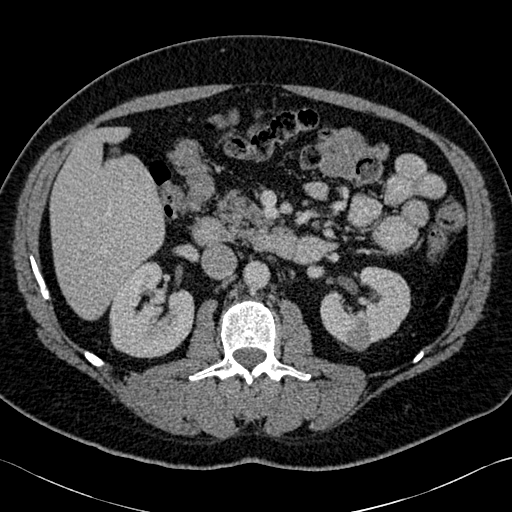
Picture 1: Axial slice of a contrast-enhanced CT, soft-tissue window.
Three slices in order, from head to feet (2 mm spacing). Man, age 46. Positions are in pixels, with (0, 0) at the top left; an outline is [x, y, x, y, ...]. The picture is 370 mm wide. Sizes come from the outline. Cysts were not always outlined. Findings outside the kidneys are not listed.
| Finding | Details | Position |
|---|---|---|
| Right kidney | 70 × 60 mm | outline [154, 263, 159, 265, 162, 274, 157, 287, 165, 288, 167, 298, 172, 292, 180, 290, 191, 294, 193, 301, 193, 318, 189, 332, 173, 350, 159, 356, 138, 357, 122, 352, 113, 345, 110, 330, 110, 312, 118, 287, 140, 266] |
| Tumor in the middle part of the left kidney | 22 mm in long axis | outline [363, 321, 368, 325, 371, 339, 365, 349, 359, 351, 348, 345, 346, 335, 347, 330, 356, 322] |
| Left kidney | – | outline [377, 267, 399, 274, 409, 288, 410, 305, 399, 327, 388, 336, 370, 343, 372, 334, 364, 320, 356, 322, 347, 330, 347, 344, 326, 330, 320, 311, 326, 295, 331, 292, 337, 293, 344, 305, 355, 312, 377, 299, 371, 288, 360, 280, 363, 268] |
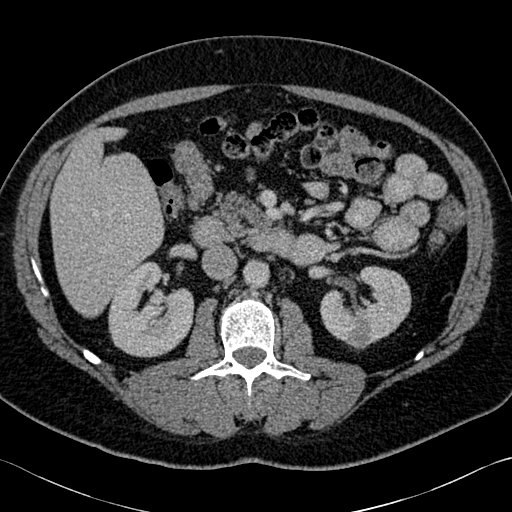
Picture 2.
| Finding | Details | Position |
|---|---|---|
| Right kidney | 69 × 60 mm | outline [145, 263, 155, 263, 159, 267, 162, 277, 155, 287, 164, 294, 183, 287, 190, 291, 193, 300, 192, 320, 186, 334, 170, 350, 154, 356, 138, 356, 123, 351, 114, 345, 109, 329, 109, 310, 117, 287] |
| Tumor in the middle part of the left kidney | 21 × 17 mm | outline [363, 321, 367, 323, 371, 337, 365, 347, 357, 348, 348, 343, 348, 333, 356, 322] |
| Left kidney | – | outline [379, 267, 400, 274, 409, 287, 410, 308, 405, 319, 387, 335, 369, 343, 371, 337, 367, 323, 362, 320, 356, 322, 348, 331, 347, 343, 326, 329, 320, 309, 321, 301, 326, 293, 337, 291, 343, 298, 344, 305, 364, 307, 376, 300, 372, 287, 360, 277, 362, 269] |
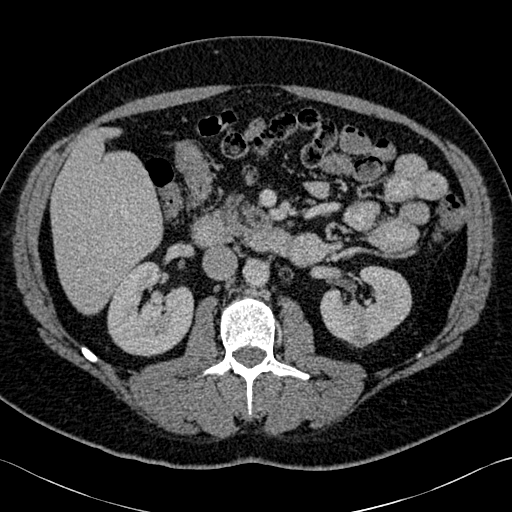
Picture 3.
| Finding | Details | Position |
|---|---|---|
| Right kidney | 68 × 60 mm | outline [153, 263, 158, 265, 162, 278, 151, 291, 143, 291, 138, 309, 140, 309, 154, 291, 164, 295, 173, 288, 183, 286, 188, 288, 193, 299, 191, 321, 181, 339, 168, 350, 147, 356, 132, 354, 115, 345, 108, 328, 108, 311, 121, 280, 138, 266] |
| Tumor in the middle part of the left kidney | 18 × 14 mm | outline [358, 324, 364, 324, 368, 330, 368, 341, 366, 345, 361, 347, 356, 347, 350, 344, 349, 336, 352, 328] |
| Left kidney | – | outline [376, 266, 399, 273, 409, 286, 411, 305, 405, 319, 387, 334, 368, 343, 366, 325, 358, 323, 350, 331, 349, 343, 327, 329, 320, 307, 327, 292, 337, 290, 345, 304, 364, 307, 376, 299, 372, 286, 360, 277, 362, 268] |
Pathology of the tumor in the middle part of the left kidney: papillary RCC.